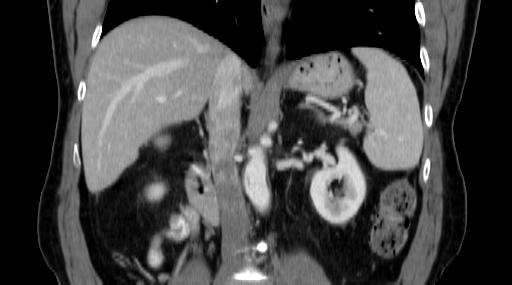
TECHNIQUE: Contrast-enhanced CT, coronal reformat, soft-tissue window.
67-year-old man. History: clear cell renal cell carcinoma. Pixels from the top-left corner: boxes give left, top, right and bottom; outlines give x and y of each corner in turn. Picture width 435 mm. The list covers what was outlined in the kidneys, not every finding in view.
FINDINGS:
1. The picture shows the right kidney (part 1 of 2), 17 × 13 mm; <outline>159 182 163 188 162 193 157 199 150 199 147 195 147 189 149 185</outline>.
2. The right kidney (part 2 of 2) is seen (10 × 6 mm); <box>157 138 167 146</box>.
3. The picture shows the left kidney, 67 × 48 mm; <outline>344 147 357 161 365 179 365 195 356 213 346 222 336 225 323 219 316 210 310 196 310 185 315 171 323 165 335 163 337 148</outline>.